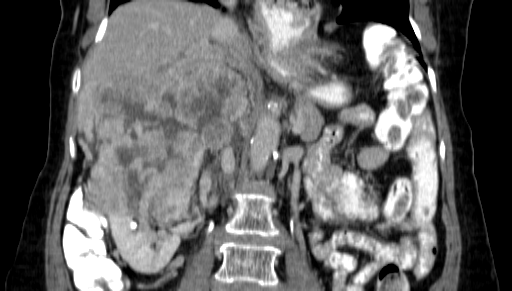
Coronal reformat of a delayed-phase CT, soft-tissue window (W 400, L 90).
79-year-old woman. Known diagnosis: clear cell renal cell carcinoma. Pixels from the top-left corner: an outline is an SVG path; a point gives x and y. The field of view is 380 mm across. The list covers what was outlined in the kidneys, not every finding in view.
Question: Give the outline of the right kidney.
Answer: Outline M131 216L157 224L178 222L181 235L180 244L170 260L158 272L150 274L137 272L122 259L111 234L109 217Z, 57 × 40 mm.
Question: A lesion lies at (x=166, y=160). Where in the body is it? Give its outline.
Answer: Mass in the right kidney, 153 mm in long axis, averaging 100 HU; outline M199 40H208L217 44L224 53L227 65L241 75L245 81L247 102L243 115L233 124V132L228 142L219 149L206 150L190 198L187 217L171 223H157L130 215H107L94 209L87 197V183L90 170L97 159L96 148L100 139L95 129L96 95L106 87L120 85L129 79L154 76L179 58L191 44Z.